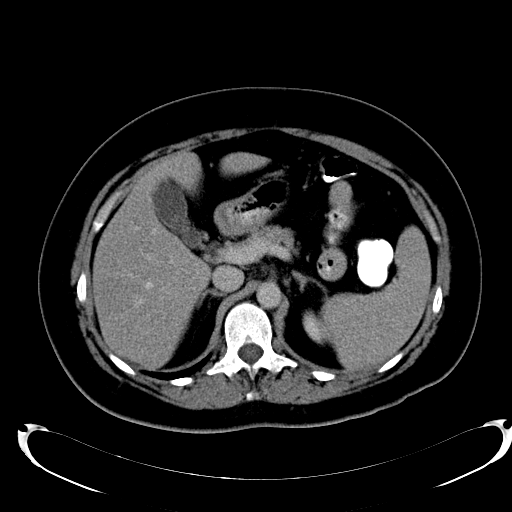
Picture 1: Axial slice of a contrast-enhanced CT, soft-tissue window (W 300, L 70).
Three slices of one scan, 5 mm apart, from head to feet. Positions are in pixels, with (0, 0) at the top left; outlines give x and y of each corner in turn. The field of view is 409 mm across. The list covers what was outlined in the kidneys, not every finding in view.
FINDINGS: Left kidney: 28 × 14 mm; <outline>307 311 312 312 316 315 323 330 324 340 321 343 316 342 310 338 304 329 302 319 304 313</outline>.
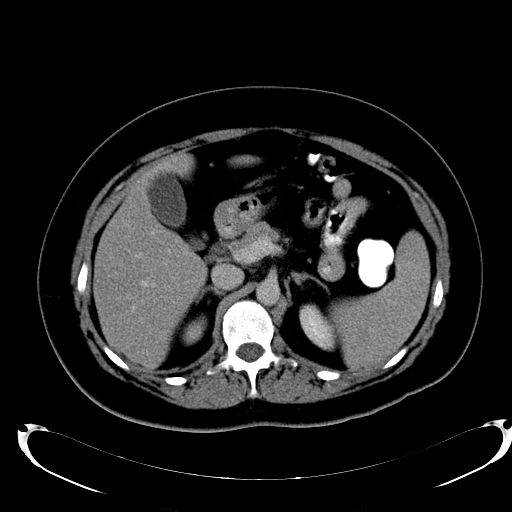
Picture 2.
FINDINGS:
1. The picture shows the right kidney, 28 × 15 mm; <outline>204 316 206 319 206 327 201 337 192 344 188 345 185 344 182 339 182 335 185 326 196 318</outline>.
2. Left kidney: 43 × 22 mm; <outline>314 304 326 317 334 332 335 342 333 349 325 349 315 345 305 335 300 324 299 315 301 305</outline>.
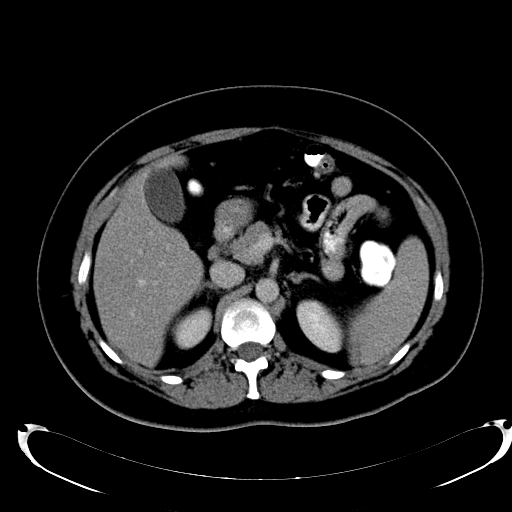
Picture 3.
FINDINGS:
1. The right kidney is seen (40 × 26 mm); <outline>207 307 212 316 210 327 204 338 192 347 179 348 176 344 172 333 173 327 178 319 195 309</outline>.
2. The left kidney is seen (51 mm in long axis); <outline>300 300 317 300 330 309 338 320 343 333 343 343 339 350 334 352 323 350 304 334 296 313</outline>.